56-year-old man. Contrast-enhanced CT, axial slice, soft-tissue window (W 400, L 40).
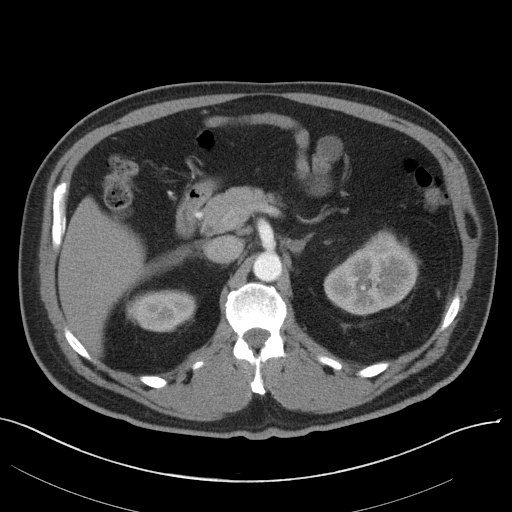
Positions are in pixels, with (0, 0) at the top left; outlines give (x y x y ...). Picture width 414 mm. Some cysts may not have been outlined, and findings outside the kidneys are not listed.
- Right kidney: 58 × 35 mm, mean 75 HU; outline (149 291 185 291 194 296 196 305 192 318 171 331 148 330 127 318 126 314 127 302)
- Left kidney: 79 × 57 mm, mean 70 HU; outline (378 231 389 231 415 257 415 284 403 300 374 313 356 314 345 311 328 300 324 287 327 274)